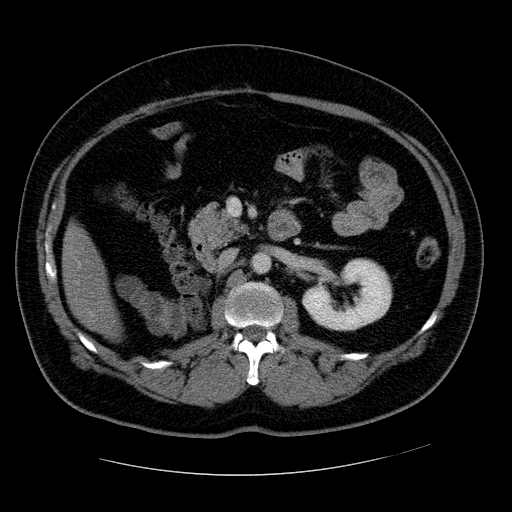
Contrast-enhanced CT, axial slice, soft-tissue window (W 400, L 90).
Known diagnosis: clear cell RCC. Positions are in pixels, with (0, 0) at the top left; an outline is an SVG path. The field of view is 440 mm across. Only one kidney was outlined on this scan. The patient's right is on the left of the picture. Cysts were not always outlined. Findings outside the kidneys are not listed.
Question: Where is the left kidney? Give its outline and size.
Answer: Outline M365 258L383 266L390 279L392 297L385 315L372 323L350 331L332 330L315 323L302 304L304 291L317 278L331 272L339 274L351 259Z, 79 mm in long axis.